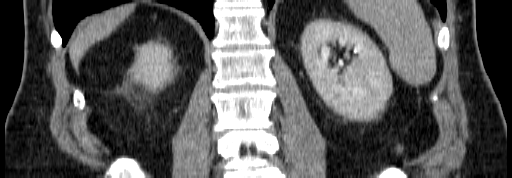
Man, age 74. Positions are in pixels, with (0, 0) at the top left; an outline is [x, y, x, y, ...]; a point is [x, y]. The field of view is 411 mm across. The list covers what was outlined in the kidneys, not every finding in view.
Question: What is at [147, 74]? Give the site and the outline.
Answer: Right kidney, 4.7 cm in long axis; outline [162, 38, 173, 50, 177, 73, 173, 83, 153, 95, 131, 83, 127, 70, 133, 61, 137, 44].
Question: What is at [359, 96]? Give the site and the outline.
Answer: Left kidney, 9.5 cm in long axis; outline [316, 19, 349, 22, 365, 32, 381, 50, 391, 75, 392, 92, 385, 108, 374, 120, 347, 121, 322, 101, 309, 80, 299, 49, 301, 34, 307, 22].
Delayed-phase CT, coronal reformat, soft-tissue window.